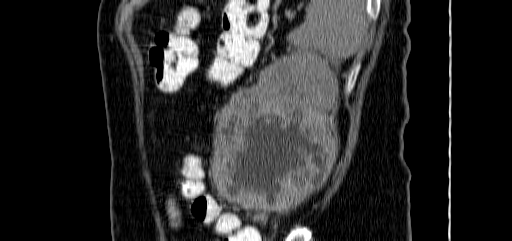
Contrast-enhanced CT (delayed phase), sagittal reformat, soft-tissue window.
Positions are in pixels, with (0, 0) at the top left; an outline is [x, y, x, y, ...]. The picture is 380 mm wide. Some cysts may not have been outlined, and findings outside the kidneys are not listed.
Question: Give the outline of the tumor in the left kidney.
Answer: Outline [296, 49, 309, 49, 326, 59, 338, 82, 338, 104, 329, 113, 338, 136, 339, 148, 325, 183, 304, 202, 282, 214, 258, 214, 230, 204, 217, 196, 209, 175, 217, 111, 238, 87, 250, 87, 256, 82, 259, 71], 130 × 96 mm.
Tissue diagnosis of the tumor in the left kidney: clear cell RCC.